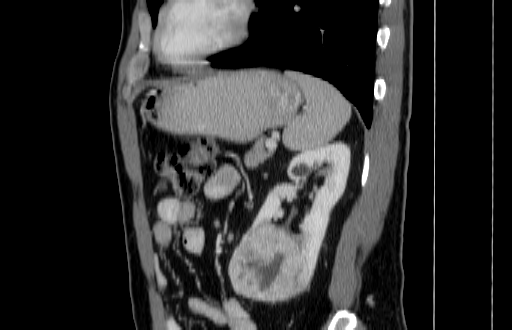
Contrast-enhanced CT, sagittal reformat, soft-tissue window.
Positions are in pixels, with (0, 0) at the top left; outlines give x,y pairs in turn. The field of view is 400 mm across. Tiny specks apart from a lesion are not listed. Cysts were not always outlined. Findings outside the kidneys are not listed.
[{"finding": "mass in the left kidney", "details": "68 × 62 mm", "outline": "(260,224,274,224,290,233,314,269,305,290,295,297,274,303,253,300,236,293,228,275,228,264,249,228)"}, {"finding": "left kidney", "outline": "(333,141,341,141,350,151,347,182,343,194,330,211,314,267,284,228,275,223,252,226,252,223,268,192,279,183,291,181,287,175,287,168,292,157,300,151,311,151)"}]
Tissue diagnosis of the mass in the left kidney: clear cell renal cell carcinoma.